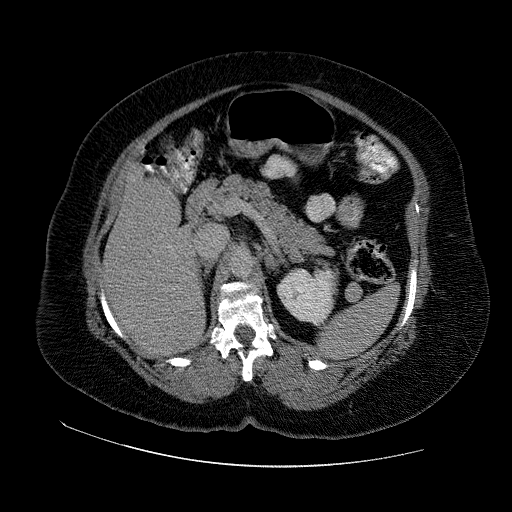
Axial slice of a contrast-enhanced CT (delayed phase), soft-tissue window.
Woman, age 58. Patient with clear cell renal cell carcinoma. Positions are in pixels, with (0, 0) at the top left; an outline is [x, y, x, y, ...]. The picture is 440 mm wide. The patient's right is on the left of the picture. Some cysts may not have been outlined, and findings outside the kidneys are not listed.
- Left kidney: 54 mm in long axis; outline [294, 268, 302, 268, 311, 273, 318, 268, 329, 268, 338, 280, 334, 307, 324, 323, 319, 325, 295, 318, 278, 297, 278, 283, 287, 271]